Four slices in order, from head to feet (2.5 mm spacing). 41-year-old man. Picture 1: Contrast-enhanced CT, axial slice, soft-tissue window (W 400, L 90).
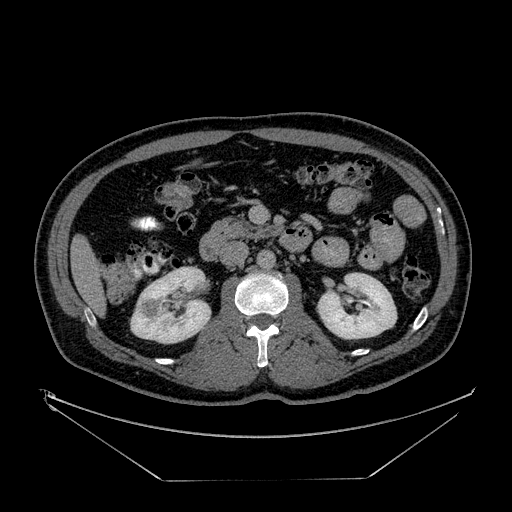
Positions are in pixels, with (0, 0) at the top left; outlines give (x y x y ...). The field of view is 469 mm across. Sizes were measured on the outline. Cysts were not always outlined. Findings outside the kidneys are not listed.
The region outlined for the mass in the middle part of the right kidney is seen; outline (150 298 155 299 159 303 157 315 154 318 147 318 141 310 143 301). The right kidney is seen (86 × 63 mm); outline (183 266 195 266 201 269 205 275 206 292 203 296 210 306 211 312 210 318 199 332 182 341 165 344 141 338 131 332 129 323 139 294 149 283). Left kidney: 76 × 64 mm; outline (361 272 377 278 386 287 394 301 397 318 394 327 377 336 344 339 328 330 316 310 319 296 332 283 341 282 345 274).
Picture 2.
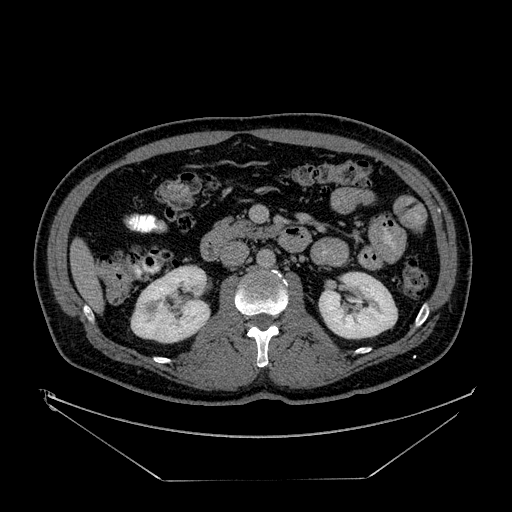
Outer part of the region outlined for the mass in the middle part of the right kidney: outline (153 300 157 302 157 309 155 313 150 314 145 311 144 306 146 301). The picture shows the right kidney, 86 × 62 mm; outline (183 265 195 265 205 271 206 290 202 297 209 305 210 315 195 334 180 341 163 343 133 333 130 319 138 297 149 283). Left kidney: 75 × 63 mm; outline (358 271 377 278 386 287 395 303 398 316 393 327 375 336 349 339 337 335 324 323 318 308 319 296 324 287 333 280 336 280 339 275).
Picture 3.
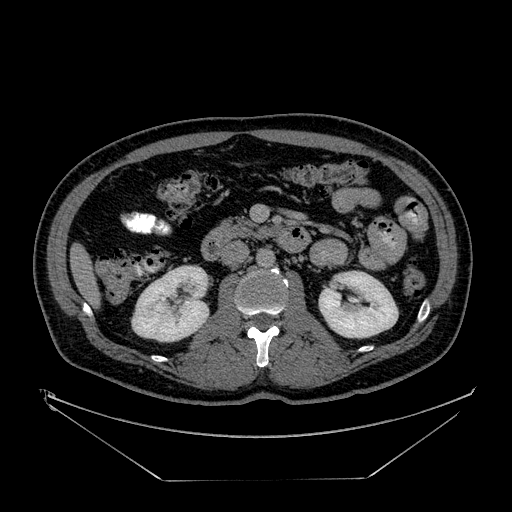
Right kidney: 86 × 62 mm; outline (182 265 195 265 204 269 208 285 202 300 208 305 209 314 196 332 178 341 162 342 138 336 134 332 131 319 138 296 151 282). Left kidney: 76 × 63 mm; outline (349 270 363 271 376 278 390 292 398 309 398 318 392 327 373 336 341 336 328 327 320 313 319 294 333 275).
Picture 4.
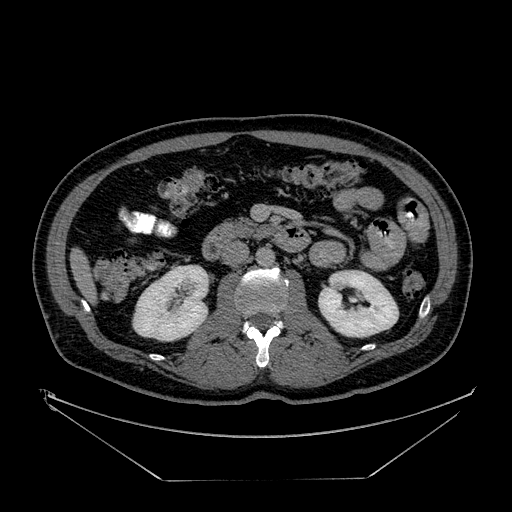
Right kidney: 86 × 58 mm; outline (179 265 199 265 205 269 209 284 203 300 208 311 195 331 174 341 160 341 141 336 134 331 132 320 135 306 146 287). The left kidney is seen (77 × 63 mm); outline (345 269 358 269 377 278 398 307 399 315 396 323 386 330 364 337 345 336 337 332 322 315 318 304 319 292 327 284 329 275).
Pathology of the mass in the middle part of the right kidney: clear cell renal cell carcinoma.